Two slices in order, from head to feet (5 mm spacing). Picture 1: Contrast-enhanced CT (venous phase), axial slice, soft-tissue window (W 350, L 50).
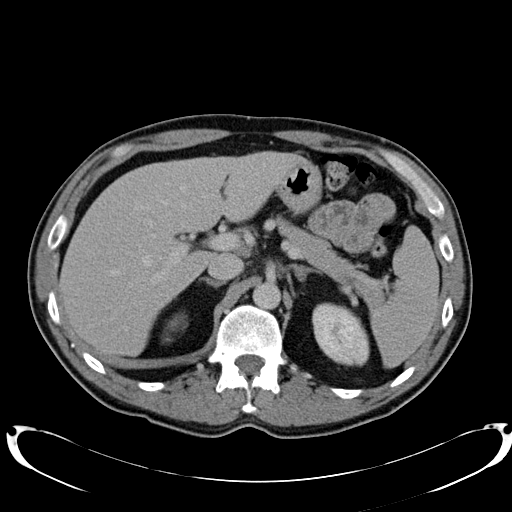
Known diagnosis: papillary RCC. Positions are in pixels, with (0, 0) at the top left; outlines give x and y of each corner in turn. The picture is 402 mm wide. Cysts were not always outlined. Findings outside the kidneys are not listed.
| Finding | Details | Position |
|---|---|---|
| Right kidney | – | <outline>178 313 184 313 186 316 186 327 182 330 170 332 170 341 162 341 164 331 169 320</outline> |
| Left kidney | 6.0 × 3.9 cm | <outline>331 303 344 306 360 319 369 343 369 356 363 365 337 363 321 351 314 337 311 320 312 311 317 304</outline> |
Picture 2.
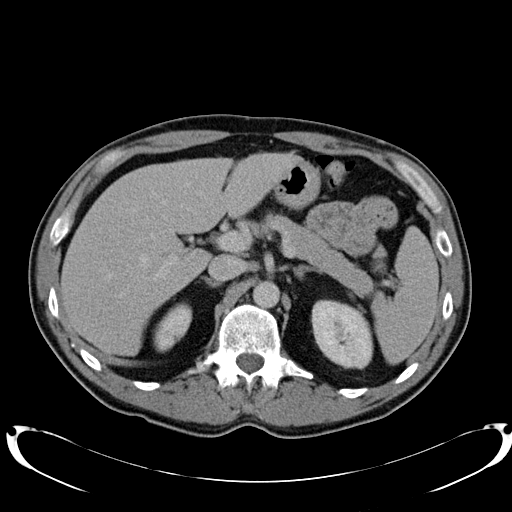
| Finding | Details | Position |
|---|---|---|
| Right kidney | 4.4 × 2.2 cm | <outline>180 303 187 304 191 310 191 320 187 331 171 348 166 351 158 351 154 344 154 335 160 319 175 305</outline> |
| Left kidney | 6.5 × 4.4 cm | <outline>324 299 337 301 362 313 369 324 373 344 371 360 361 369 345 368 331 361 319 350 310 319 312 307 317 301</outline> |